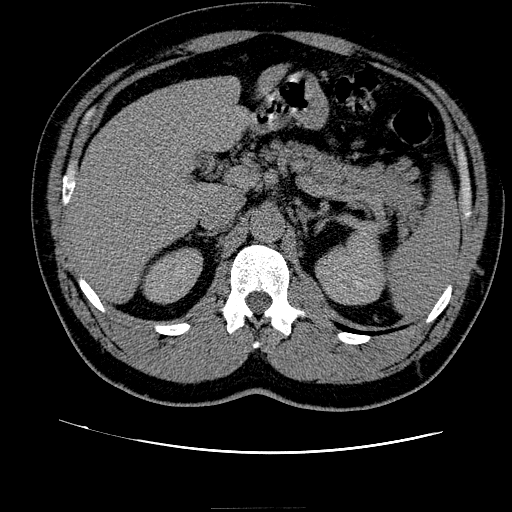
Delayed-phase CT, axial slice, soft-tissue window (W 300, L 70), mean of 5 thin slices.
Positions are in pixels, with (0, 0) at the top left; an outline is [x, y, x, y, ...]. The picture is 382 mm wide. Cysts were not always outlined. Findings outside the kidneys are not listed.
- Right kidney: 5.3 × 3.4 cm, averaging 85 HU; outline [182, 248, 193, 248, 199, 251, 202, 256, 202, 268, 194, 284, 184, 297, 165, 304, 153, 302, 146, 298, 143, 285, 147, 272, 155, 261]
- Left kidney: 6.6 × 5.3 cm, averaging 80 HU; outline [362, 221, 372, 222, 378, 230, 384, 277, 382, 290, 378, 299, 370, 303, 340, 304, 328, 298, 315, 272, 316, 263, 335, 246, 344, 244]